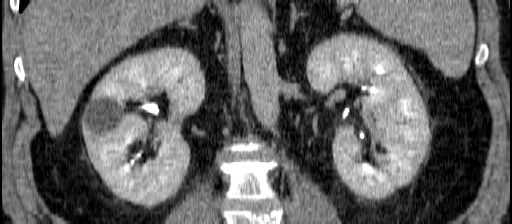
Contrast-enhanced CT (delayed phase), coronal reformat, soft-tissue window (W 360, L 60).
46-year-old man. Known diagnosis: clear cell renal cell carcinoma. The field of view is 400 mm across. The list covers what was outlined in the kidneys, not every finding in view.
The picture shows a cyst in the middle part of the right kidney, 35 × 32 mm. The right kidney is seen (129 × 88 mm). The picture shows the left kidney, 136 mm in long axis.